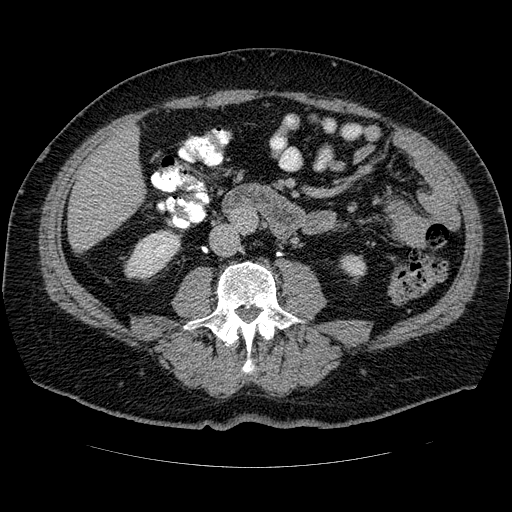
Picture 1: Contrast-enhanced CT (delayed phase), axial slice, soft-tissue window.
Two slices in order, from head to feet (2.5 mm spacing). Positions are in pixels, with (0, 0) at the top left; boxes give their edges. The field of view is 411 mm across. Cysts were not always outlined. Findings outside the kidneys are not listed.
Right kidney: 5.4 × 3.0 cm; box (left=123, top=230, right=180, bottom=279). Left kidney: 2.4 × 2.0 cm; box (left=339, top=254, right=366, bottom=281).
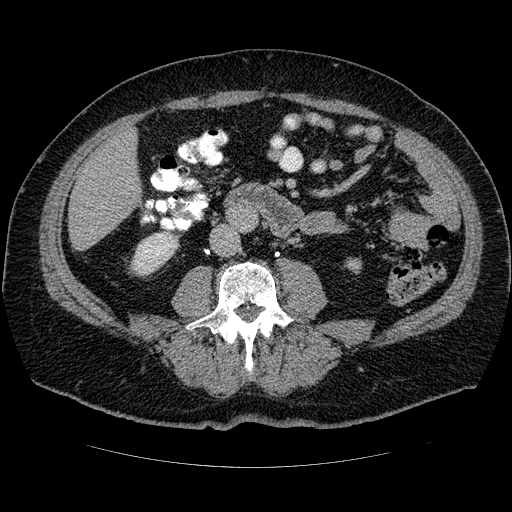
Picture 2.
The picture shows the right kidney, 5.0 cm in long axis; box (left=128, top=232, right=178, bottom=277). Left kidney: 1.6 × 1.3 cm; box (left=344, top=257, right=362, bottom=274).